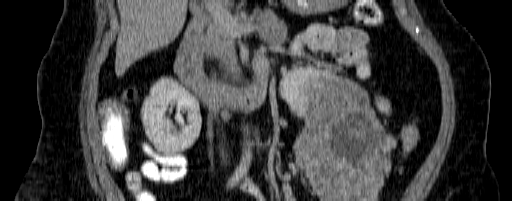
Delayed-phase CT, coronal reformat, soft-tissue window (W 400, L 90).
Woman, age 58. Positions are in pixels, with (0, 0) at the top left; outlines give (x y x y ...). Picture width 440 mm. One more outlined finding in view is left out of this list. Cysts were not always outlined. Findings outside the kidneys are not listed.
- Right kidney: 66 mm in long axis; outline (159 79 174 79 198 102 201 127 195 141 186 150 172 150 167 153 157 150 145 133 141 108 151 88)
- Left kidney: outline (310 64 318 71 309 76 306 82 298 115 281 97 279 84 282 76 289 70)